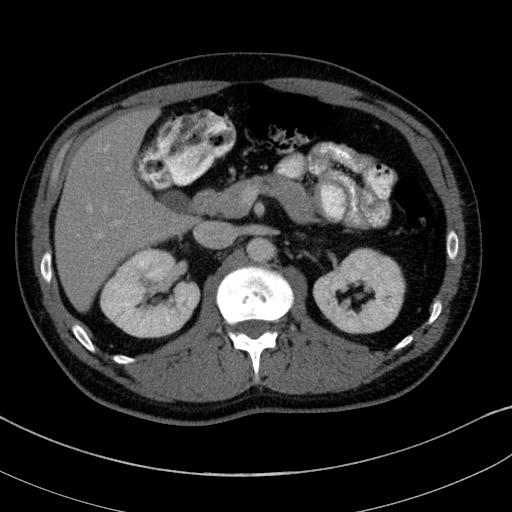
Picture 1: Venous-phase CT, axial slice, soft-tissue window (W 450, L 110), mean of 3 thin slices.
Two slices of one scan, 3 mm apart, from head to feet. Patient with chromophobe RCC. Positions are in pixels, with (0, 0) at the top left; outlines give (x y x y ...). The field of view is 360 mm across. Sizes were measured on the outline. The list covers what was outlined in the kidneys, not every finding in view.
[{"finding": "right kidney", "details": "7.1 × 6.2 cm", "outline": "(146 250 160 250 173 256 181 273 180 278 189 279 196 284 199 290 199 299 189 319 177 331 160 337 135 337 124 332 103 314 99 302 100 294 117 268 132 255)"}, {"finding": "left kidney", "details": "6.5 × 6.0 cm, averaging 165 HU", "outline": "(360 248 368 248 395 260 403 278 404 291 396 317 383 329 370 333 350 333 339 330 324 317 312 290 317 278 333 270 343 258)"}]
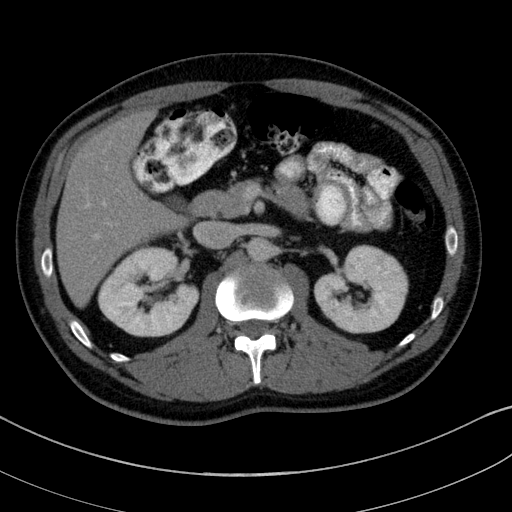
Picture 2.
[{"finding": "right kidney", "details": "7.1 × 6.4 cm", "outline": "(162 247 176 255 184 282 197 288 197 302 187 320 171 334 156 337 131 335 103 315 98 305 99 289 117 264 141 248)"}, {"finding": "left kidney", "details": "6.6 cm in long axis, averaging 170 HU", "outline": "(367 245 379 248 397 259 405 274 407 289 403 305 394 322 379 331 352 333 340 329 323 314 316 301 314 288 320 276 341 266 354 247)"}]